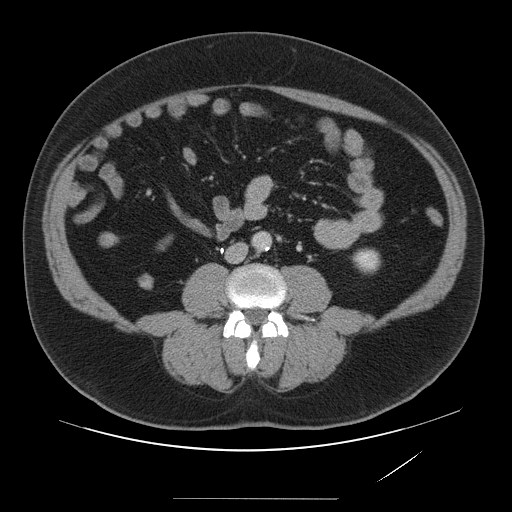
Picture 1: Contrast-enhanced CT, axial slice, soft-tissue window (W 400, L 40).
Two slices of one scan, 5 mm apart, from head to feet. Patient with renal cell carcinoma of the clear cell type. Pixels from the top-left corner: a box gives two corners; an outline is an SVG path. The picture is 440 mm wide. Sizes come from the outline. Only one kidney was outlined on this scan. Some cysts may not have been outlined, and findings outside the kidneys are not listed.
- Left kidney: 26 × 22 mm; outline M365 248L377 251L380 256V264L378 269L371 273H364L354 265L352 258L354 252Z
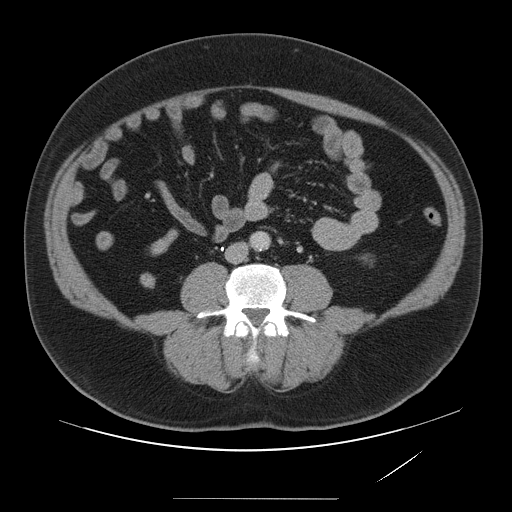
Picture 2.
- Left kidney: 5 mm in long axis; box x1=362 y1=256 x2=367 y2=260